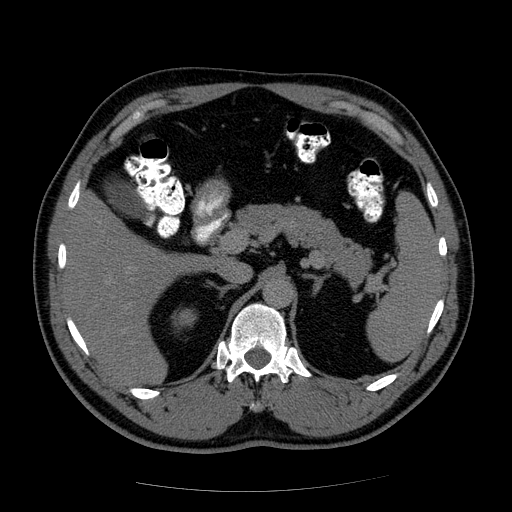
Picture 1: Axial slice of a contrast-enhanced CT (delayed phase), soft-tissue window.
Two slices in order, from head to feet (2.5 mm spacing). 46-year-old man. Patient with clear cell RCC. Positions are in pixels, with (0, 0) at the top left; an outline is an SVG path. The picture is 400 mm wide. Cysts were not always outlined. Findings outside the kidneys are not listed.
- Right kidney: 2.1 cm in long axis; outline M184 308L194 309L197 317L194 323L191 326L186 325L180 329H177L171 318L173 312Z
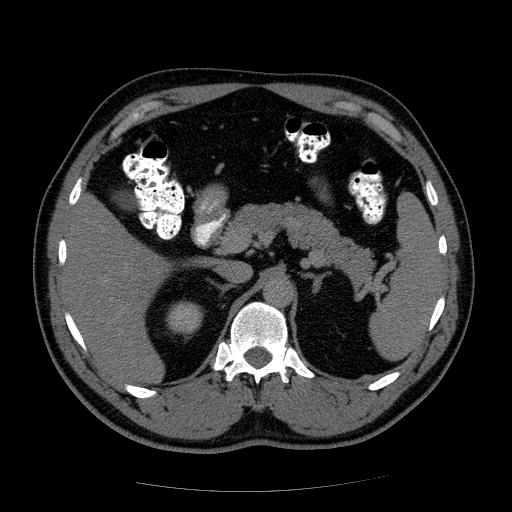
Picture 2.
- Right kidney: 3.3 cm in long axis; outline M179 300H189L201 305L204 310V317L201 326L190 337H184L181 334L173 333L166 326L165 318L169 306L171 303Z